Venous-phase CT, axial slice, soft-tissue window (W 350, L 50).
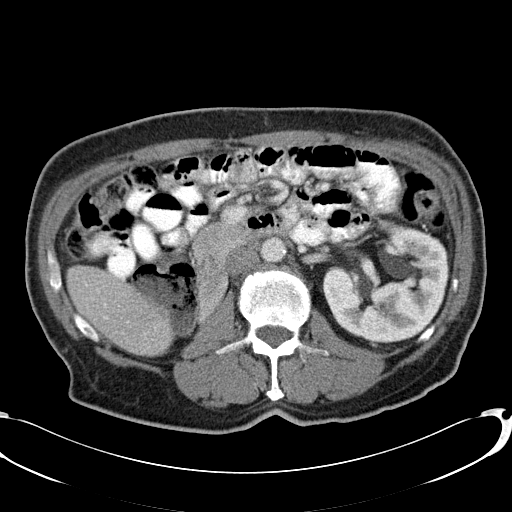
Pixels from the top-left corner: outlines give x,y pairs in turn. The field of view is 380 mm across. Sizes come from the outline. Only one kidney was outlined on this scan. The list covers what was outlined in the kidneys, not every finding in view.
The left kidney is seen; outline (399,228,406,228,438,240,446,255,446,285,436,314,418,332,405,339,378,342,348,330,336,320,323,291,323,280,329,269,340,268,349,273,361,297,359,307,364,309,372,305,373,291,390,283,404,283,413,291,417,286,421,272,414,259,410,255,395,254,391,242,392,232).